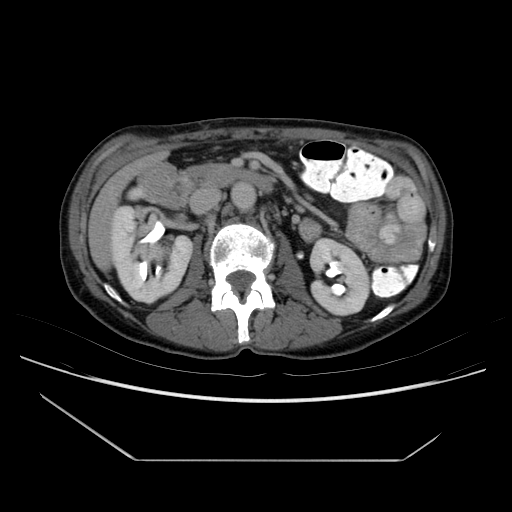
Axial slice of a contrast-enhanced CT, soft-tissue window (W 450, L 110).
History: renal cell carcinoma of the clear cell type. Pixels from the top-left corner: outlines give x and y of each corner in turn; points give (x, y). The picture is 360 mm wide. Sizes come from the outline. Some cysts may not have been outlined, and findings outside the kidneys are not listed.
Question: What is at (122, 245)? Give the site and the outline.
Answer: Right kidney; <outline>133 187 141 190 142 197 138 203 148 207 156 229 164 229 165 236 186 235 192 244 186 271 178 287 153 303 136 301 130 297 119 283 112 260 112 216 119 205 126 203 126 193</outline>.
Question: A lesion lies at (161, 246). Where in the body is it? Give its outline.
Answer: Edge of the tumor in the right kidney, 21 mm in long axis; <outline>160 243 165 243 170 250 169 255 162 261 156 259 149 259 144 257 141 251 142 247 145 246</outline>.
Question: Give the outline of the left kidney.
Answer: <outline>320 239 331 239 347 246 363 264 368 276 368 294 361 309 354 313 333 314 321 306 310 287 316 276 309 260 312 247</outline>, 58 × 42 mm, about 210 HU.